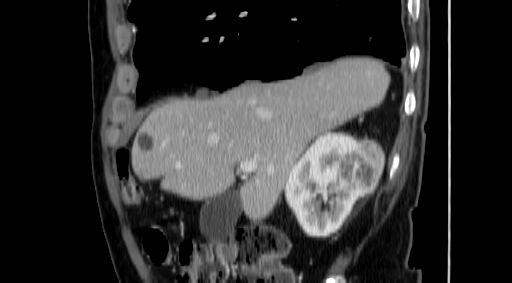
Contrast-enhanced CT, sagittal reformat, soft-tissue window.
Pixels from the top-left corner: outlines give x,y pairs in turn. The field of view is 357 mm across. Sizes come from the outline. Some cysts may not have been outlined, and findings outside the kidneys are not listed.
Right kidney: 78 mm in long axis; outline (325,133,349,133,357,142,332,164,329,184,334,192,358,199,337,231,323,239,316,239,302,232,286,203,284,191,293,165,316,137). The picture shows a right renal mass, 47 × 34 mm; outline (359,140,376,140,382,147,385,159,381,178,374,192,367,196,348,196,333,192,330,184,334,162).
Tissue diagnosis of the right renal mass: clear cell renal cell carcinoma.